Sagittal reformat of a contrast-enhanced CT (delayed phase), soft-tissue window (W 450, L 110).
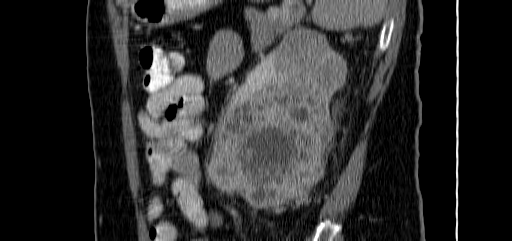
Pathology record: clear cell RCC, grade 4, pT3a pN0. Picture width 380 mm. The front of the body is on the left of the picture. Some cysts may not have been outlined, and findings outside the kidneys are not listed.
The left kidney is seen. A mass in the left kidney is seen (14.1 × 8.6 cm).